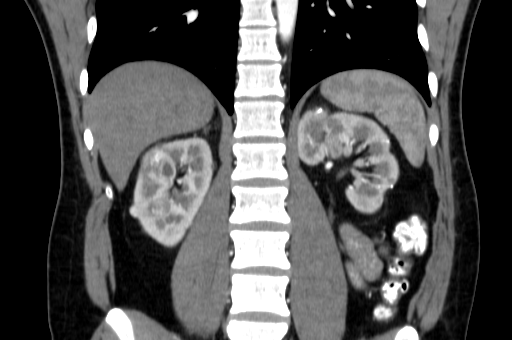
Coronal reformat of an arterial-phase CT, soft-tissue window (W 350, L 50).
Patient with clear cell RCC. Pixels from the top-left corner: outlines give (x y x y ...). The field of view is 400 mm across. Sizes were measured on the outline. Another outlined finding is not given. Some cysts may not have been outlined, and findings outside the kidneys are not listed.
| Finding | Details | Position |
|---|---|---|
| Tumor in the upper pole of the right kidney | 30 × 28 mm, mean 90 HU | outline (154 146 158 146 169 153 175 163 176 169 175 175 169 179 160 182 155 182 147 179 139 173 141 160 144 153) |
| Right kidney | – | outline (195 135 204 138 209 146 213 163 211 179 204 198 180 241 166 246 145 232 131 214 133 190 138 173 156 183 169 180 175 174 176 162 169 153 158 146 159 143) |
| Left kidney | – | outline (313 107 324 107 330 112 345 111 363 115 372 119 387 134 390 152 398 165 398 174 393 187 386 192 378 210 371 214 356 210 345 192 354 179 351 170 354 169 361 173 372 171 372 165 359 166 354 163 359 158 369 155 368 146 355 152 361 142 357 141 349 155 334 157 332 164 327 163 326 156 320 163 313 165 301 160 298 149 298 128 304 111 310 109 314 110) |